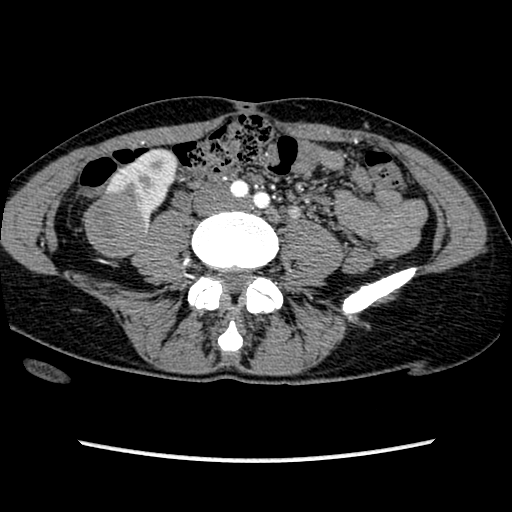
Picture 1: Axial slice of an arterial-phase CT, soft-tissue window.
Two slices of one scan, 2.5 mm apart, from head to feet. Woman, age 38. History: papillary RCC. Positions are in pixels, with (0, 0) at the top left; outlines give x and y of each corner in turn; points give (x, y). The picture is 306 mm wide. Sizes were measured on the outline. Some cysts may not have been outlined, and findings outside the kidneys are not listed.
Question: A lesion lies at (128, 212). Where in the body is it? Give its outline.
Answer: Tumor in the lower pole of the right kidney, 41 mm in long axis; <outline>105 192 131 194 146 219 147 230 141 244 126 256 113 257 102 254 94 249 86 236 84 212</outline>.
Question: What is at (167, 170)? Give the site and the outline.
Answer: Right kidney; <outline>150 149 171 150 178 163 175 180 169 188 165 200 150 217 147 227 147 219 131 194 103 192 104 188 118 167 132 162 139 155</outline>.
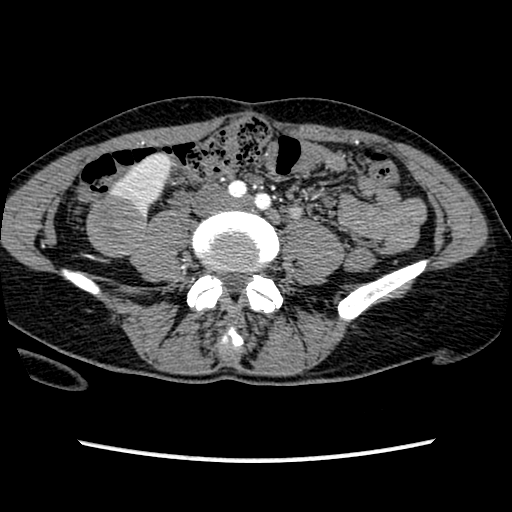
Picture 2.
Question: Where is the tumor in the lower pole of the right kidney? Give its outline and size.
Answer: <outline>107 194 129 199 136 204 146 219 143 239 136 249 118 257 104 255 95 249 86 232 86 218 91 204</outline>, 39 × 37 mm.
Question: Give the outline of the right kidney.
Answer: <outline>165 152 172 155 171 176 160 200 150 209 147 218 129 199 107 193 114 177 123 172 125 168 149 154</outline>.